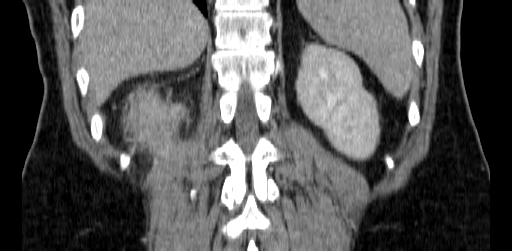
Delayed-phase CT, coronal reformat, soft-tissue window.
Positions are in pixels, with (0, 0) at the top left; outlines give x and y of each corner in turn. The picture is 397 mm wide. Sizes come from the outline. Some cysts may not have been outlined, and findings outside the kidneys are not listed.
- Edge of the region outlined for the mass in the right kidney: <outline>146 85 157 87 165 100 184 103 189 111 188 118 181 125 177 141 168 156 153 157 150 160 149 154 129 150 127 142 124 140 125 133 121 120 121 116 131 106 138 91</outline>
- Left kidney: 102 × 54 mm; <outline>307 42 317 42 345 52 357 65 364 88 375 100 379 117 379 137 373 153 365 160 354 160 332 147 322 129 313 124 305 115 298 101 295 81 302 51</outline>